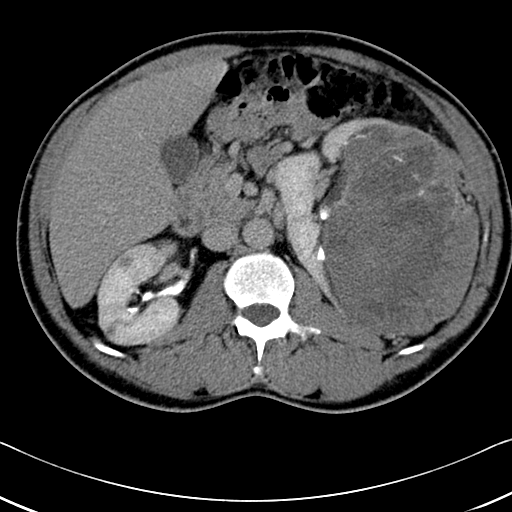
Picture 1: Delayed-phase CT, axial slice, soft-tissue window.
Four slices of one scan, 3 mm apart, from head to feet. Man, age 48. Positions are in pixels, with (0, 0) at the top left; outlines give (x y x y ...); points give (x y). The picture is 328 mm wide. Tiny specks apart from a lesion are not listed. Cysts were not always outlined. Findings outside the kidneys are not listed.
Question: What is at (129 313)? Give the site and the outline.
Answer: Right kidney, 7.1 × 5.7 cm; outline (147 242 153 242 166 254 175 252 170 260 178 261 183 270 180 280 183 288 176 298 182 313 176 327 149 343 123 345 108 340 98 323 97 294 112 261 126 249).
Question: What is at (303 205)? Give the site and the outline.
Answer: Left kidney; outline (351 124 350 134 345 138 337 163 335 182 331 183 323 194 327 197 335 186 337 192 320 228 321 263 327 284 325 292 298 260 290 245 286 218 274 184 274 171 276 164 290 154 319 150 329 133).
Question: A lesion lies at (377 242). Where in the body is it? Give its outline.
Answer: Left renal mass, 14.4 × 10.5 cm; outline (378 118 415 126 454 151 460 161 459 190 465 200 473 205 479 223 477 253 463 299 451 317 434 324 425 334 390 338 351 322 330 295 329 283 325 280 321 229 332 202 338 196 336 178 341 163 339 160 342 147 350 134 352 123 360 119).
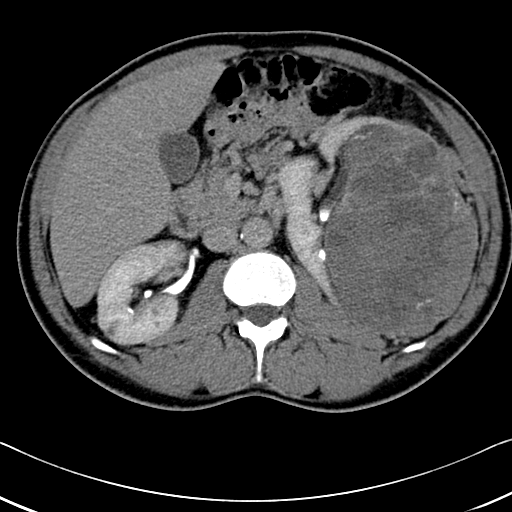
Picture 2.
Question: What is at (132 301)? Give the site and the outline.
Answer: Right kidney, 7.7 × 5.5 cm; outline (158 241 178 242 185 255 180 280 183 289 177 297 178 313 175 323 164 335 148 343 123 345 110 341 105 336 114 334 114 328 108 328 104 334 97 322 97 292 106 270 125 250).
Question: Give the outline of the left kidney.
Answer: Outline (348 128 348 132 337 149 334 176 320 197 311 202 311 211 316 212 323 200 331 197 334 188 337 191 321 235 322 262 328 282 327 292 298 261 291 248 276 173 284 161 303 154 314 154 319 158 321 167 326 167 327 161 320 156 318 145 329 131).
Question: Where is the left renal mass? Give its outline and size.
Answer: Outline (381 117 406 120 454 151 459 160 457 186 462 197 473 208 477 221 478 244 470 279 457 307 451 316 435 325 433 330 424 335 387 337 348 320 329 294 329 282 323 261 322 235 332 206 339 197 335 186 335 179 341 168 341 161 337 157 338 149 349 132 348 125 356 118), 14.6 × 10.3 cm.
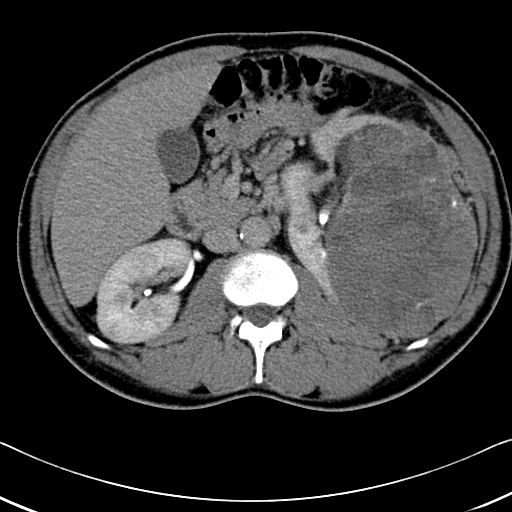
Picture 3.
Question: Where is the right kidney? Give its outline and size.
Answer: Outline (161 239 184 241 189 249 189 256 180 281 182 289 179 307 170 327 162 334 145 342 121 344 103 336 96 321 96 298 99 283 111 263 128 249), 8.0 × 5.5 cm.
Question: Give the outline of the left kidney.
Answer: Outline (330 131 341 135 336 138 333 147 334 180 319 193 310 196 317 211 325 200 331 199 329 218 322 236 323 266 328 282 326 290 302 266 289 244 287 201 280 175 284 166 298 160 314 161 316 170 326 169 326 164 316 158 314 148 318 140 329 135).
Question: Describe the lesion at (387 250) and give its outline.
Answer: Left renal mass, 14.9 × 10.3 cm; outline (357 115 409 119 429 132 437 142 450 147 457 158 458 166 452 179 462 196 471 206 477 229 477 245 470 278 457 306 451 315 422 336 391 337 352 322 327 292 329 282 324 266 323 236 332 208 341 200 335 178 342 166 335 159 334 147 341 135 331 130 328 135 325 133 339 120).
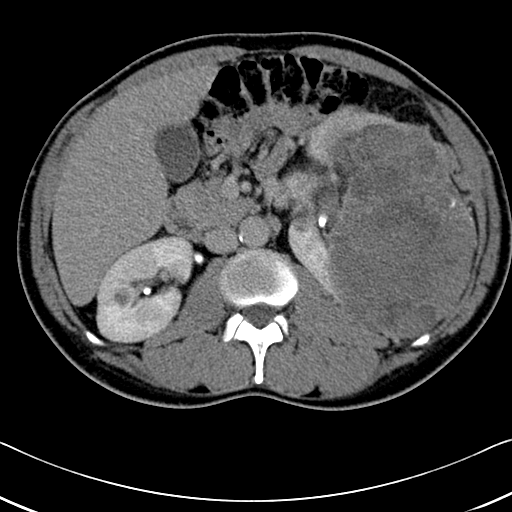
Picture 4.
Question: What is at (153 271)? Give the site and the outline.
Answer: Right kidney, 8.2 × 5.4 cm; outline (164 236 175 236 189 242 192 250 191 265 185 281 179 286 179 307 170 324 156 335 131 343 111 341 99 333 96 321 99 284 111 263 130 249).
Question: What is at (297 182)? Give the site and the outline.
Answer: Left kidney (part 1 of 2); outline (304 168 311 172 311 183 306 188 307 197 314 202 318 210 327 216 327 225 324 228 326 259 324 268 328 282 326 289 297 259 289 244 288 230 293 214 293 202 287 177 290 172).
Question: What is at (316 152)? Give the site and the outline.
Answer: Left kidney (part 2 of 2), 1.1 × 0.7 cm; outline (314 147 321 150 323 159 310 159 309 150).
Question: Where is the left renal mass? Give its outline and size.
Answer: Outline (362 110 391 117 401 123 418 124 429 131 437 141 450 147 457 164 451 174 452 182 470 206 475 228 470 275 451 315 416 337 394 338 352 321 327 292 329 282 325 268 325 234 329 231 329 219 318 208 319 194 315 195 312 201 307 196 314 169 311 160 321 161 324 157 321 150 314 147 309 149 309 144 317 129 338 111), 15.3 × 10.1 cm.
Tissue diagnosis of the left renal mass: papillary renal cell carcinoma.